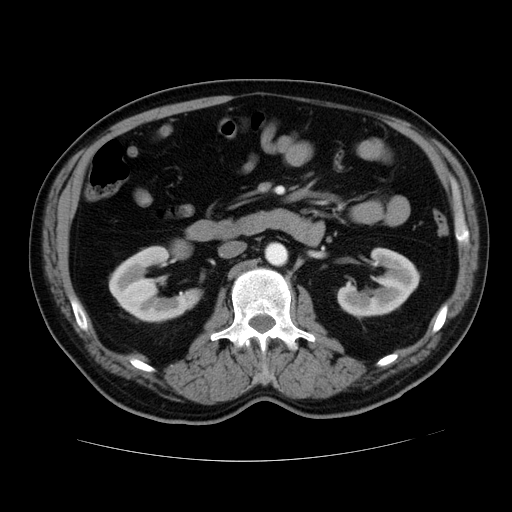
Picture 1: Axial slice of a contrast-enhanced CT, soft-tissue window (W 350, L 50).
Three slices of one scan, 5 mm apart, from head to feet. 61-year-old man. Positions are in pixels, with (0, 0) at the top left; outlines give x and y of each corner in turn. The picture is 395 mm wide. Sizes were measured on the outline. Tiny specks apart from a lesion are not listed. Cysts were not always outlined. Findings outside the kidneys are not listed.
The right kidney is seen; <outline>176 239 185 240 192 247 188 258 164 266 150 266 145 275 154 278 167 275 165 285 157 286 159 297 172 297 180 291 200 289 202 293 197 303 182 314 158 322 141 320 125 311 109 289 109 280 115 268 144 248 157 245 168 249</outline>. The left kidney is seen (mean 95 HU); <outline>373 249 391 250 412 262 419 274 418 284 399 307 390 312 359 317 345 311 338 303 337 292 350 278 358 291 378 287 370 277 383 273 385 268 380 265 372 266 367 262</outline>.
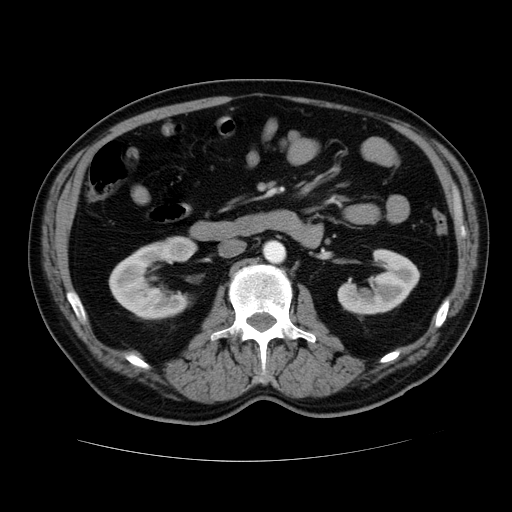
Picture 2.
Right kidney: averaging 100 HU; <outline>173 236 188 237 195 243 196 249 188 261 171 263 157 261 159 265 151 272 157 277 157 280 151 282 153 285 160 284 190 297 189 304 183 311 168 317 145 319 116 300 110 289 109 279 119 262 140 247</outline>. The picture shows the left kidney, about 100 HU; <outline>376 249 384 249 400 254 417 268 419 277 417 284 399 305 387 311 359 314 345 309 338 300 338 289 348 278 351 278 358 288 368 288 367 278 383 271 383 267 373 261 372 253</outline>.
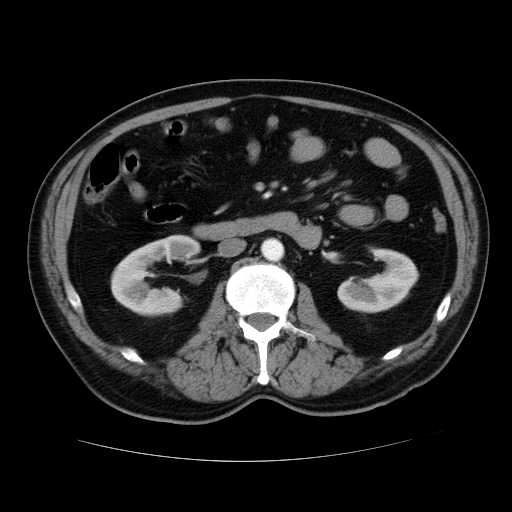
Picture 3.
The right kidney is seen; <outline>175 234 192 237 199 245 194 263 187 264 175 260 170 263 163 260 155 261 148 269 157 276 147 276 145 279 152 288 167 287 178 290 183 298 183 304 177 311 156 316 145 316 123 306 113 296 111 289 112 273 116 265 131 252 150 242</outline>. Left kidney: 66 × 48 mm; <outline>373 248 401 253 413 262 418 272 416 281 401 302 387 309 375 312 350 309 337 296 338 287 349 277 366 278 383 270 384 262 374 260 371 252</outline>.